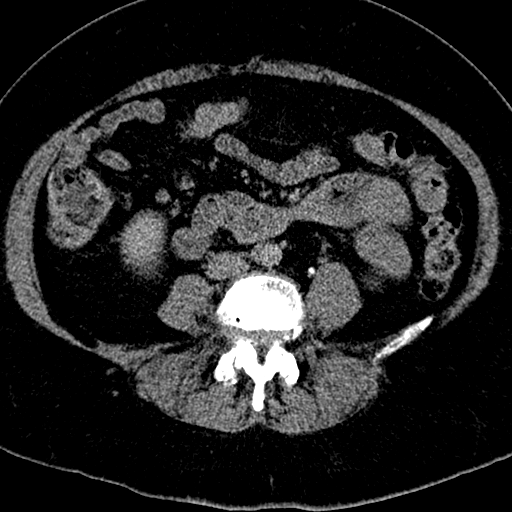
TECHNIQUE: Axial slice of a delayed-phase CT, soft-tissue window (W 300, L 70).
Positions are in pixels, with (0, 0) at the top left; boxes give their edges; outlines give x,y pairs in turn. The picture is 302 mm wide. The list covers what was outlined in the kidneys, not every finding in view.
FINDINGS:
1. The picture shows the right kidney, 40 × 28 mm; outline (147,210,160,213,165,221,162,262,158,267,157,274,150,277,136,274,124,263,118,239,132,216).
2. The picture shows the left kidney, 8 × 5 mm; box (left=365, top=278, right=377, bottom=287).